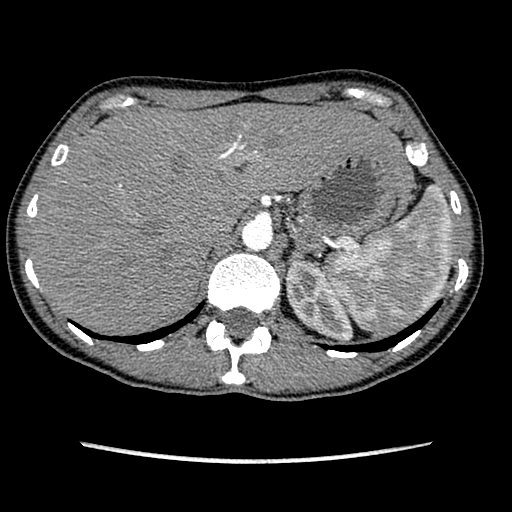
Picture 1: Axial slice of a contrast-enhanced CT (arterial phase), soft-tissue window (W 350, L 50).
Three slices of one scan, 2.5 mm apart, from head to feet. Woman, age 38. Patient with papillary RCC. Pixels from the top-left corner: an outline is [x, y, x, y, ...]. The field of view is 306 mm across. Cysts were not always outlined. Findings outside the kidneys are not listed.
Left kidney: 57 × 27 mm; outline [296, 261, 313, 262, 324, 272, 352, 327, 352, 336, 349, 340, 340, 340, 322, 334, 306, 326, 296, 315, 287, 298, 287, 273, 292, 263].
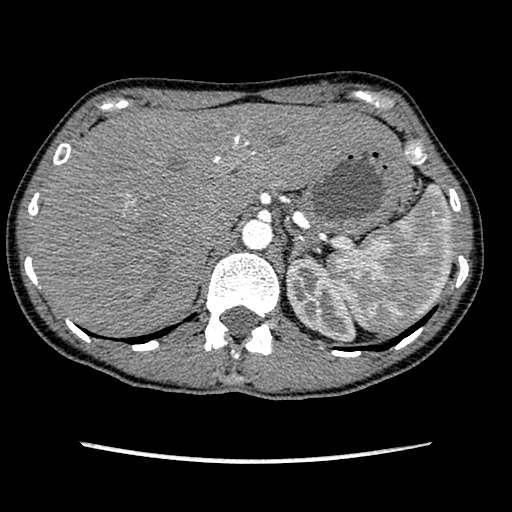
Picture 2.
The left kidney is seen (59 × 29 mm); outline [309, 257, 324, 268, 352, 320, 353, 339, 345, 341, 332, 339, 302, 323, 287, 298, 286, 277, 292, 262].
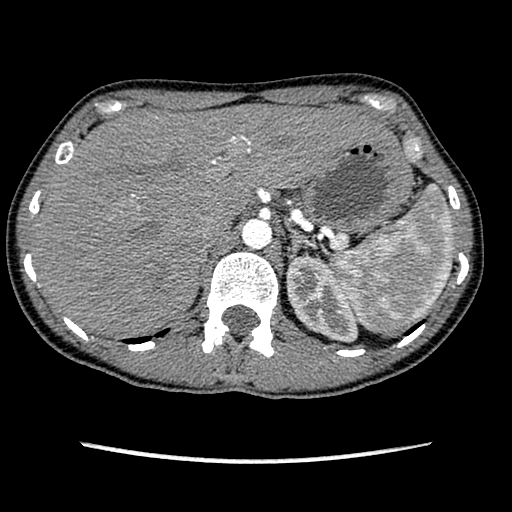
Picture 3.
Left kidney: 61 mm in long axis; outline [306, 255, 318, 257, 330, 267, 348, 300, 357, 324, 355, 340, 331, 339, 307, 328, 297, 318, 287, 295, 287, 268, 295, 258].